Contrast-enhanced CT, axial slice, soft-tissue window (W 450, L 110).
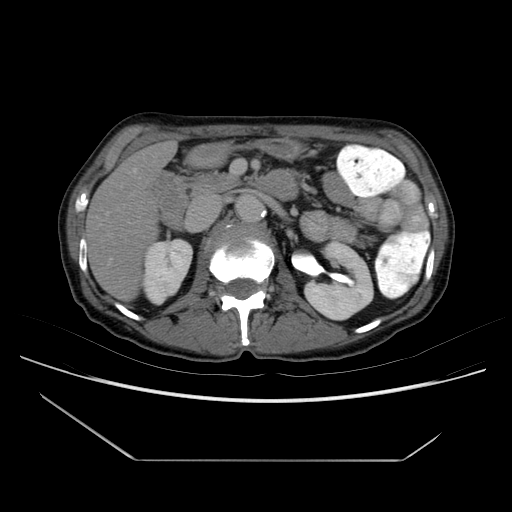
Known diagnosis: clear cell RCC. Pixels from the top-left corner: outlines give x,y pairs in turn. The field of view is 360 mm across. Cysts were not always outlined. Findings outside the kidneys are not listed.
The right kidney is seen (51 × 33 mm, mean 195 HU); outline (166,238,186,240,192,247,192,258,178,290,161,304,150,302,143,289,144,258,148,246). The left kidney is seen (56 mm in long axis, averaging 195 HU); outline (331,242,350,247,363,258,372,284,372,297,370,303,350,317,341,320,328,318,320,313,307,300,304,293,305,285,313,276,319,264,327,271,334,270,321,252,326,243).